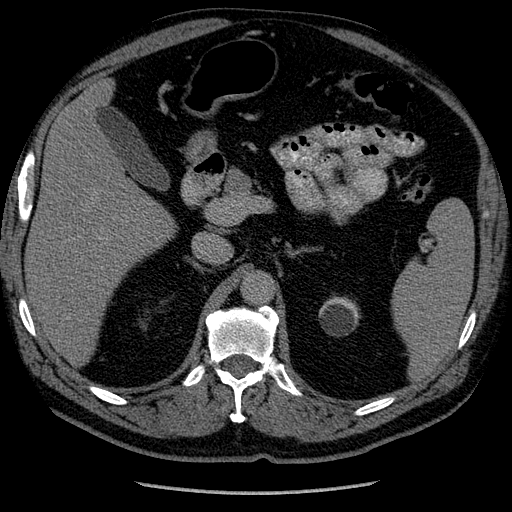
Delayed-phase CT, axial slice, soft-tissue window (W 450, L 110).
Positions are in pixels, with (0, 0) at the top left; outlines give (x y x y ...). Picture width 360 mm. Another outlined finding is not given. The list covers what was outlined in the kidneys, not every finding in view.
A left renal cyst is seen (26 × 24 mm, mean 0 HU); outline (339 303 351 308 355 320 355 325 353 331 346 335 339 336 326 333 319 321 319 318 327 305). The left kidney is seen (averaging 115 HU); outline (332 295 347 296 355 301 358 307 359 317 354 329 356 320 351 308 339 302 330 303 325 306 319 316 319 309 323 302).